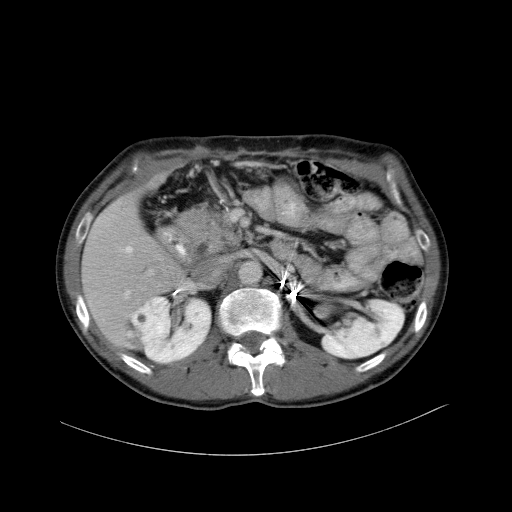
Picture 1: Contrast-enhanced CT (venous phase), axial slice, soft-tissue window.
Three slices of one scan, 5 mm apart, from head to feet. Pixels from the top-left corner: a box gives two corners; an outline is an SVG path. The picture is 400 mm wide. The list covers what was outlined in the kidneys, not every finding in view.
Right renal cyst: 0.9 × 0.8 cm; box x1=136 y1=313 x2=146 y2=323. Right kidney: 6.4 × 5.3 cm; outline M157 297H164L174 304L190 298L205 300L210 308L211 321L204 341L188 355L167 363H158L146 357L133 323L135 310Z. The left kidney is seen (7.0 cm in long axis); outline M370 299L387 300L395 302L403 309L404 321L396 338L387 346L368 356L346 359L326 352L321 345L323 327L339 320L341 312L352 302Z.
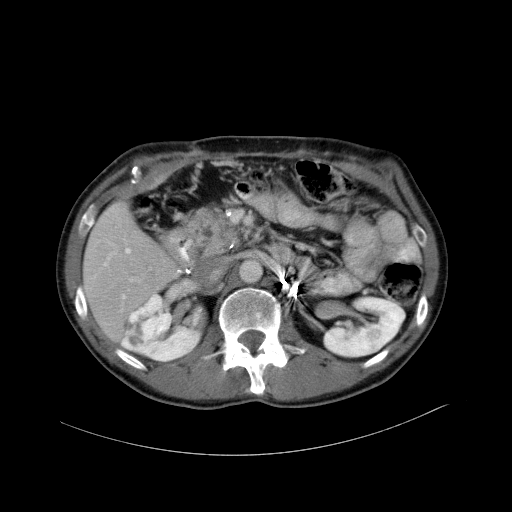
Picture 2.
Right renal cyst: 0.8 × 0.6 cm; box x1=137 y1=316 x2=146 y2=323. The right kidney is seen (6.7 × 5.2 cm); outline M156 296L170 301L172 309L180 305L186 310L185 316L196 306H201L204 310V324L199 343L188 353L168 361H158L128 347L126 341L127 337L136 338L137 327L147 319L139 315L134 319L133 313Z. Left kidney: 6.9 × 4.5 cm; outline M371 296L393 300L404 310L405 318L396 336L370 354L345 357L330 351L324 345L325 329L335 321L345 318H331L334 311L356 298Z.
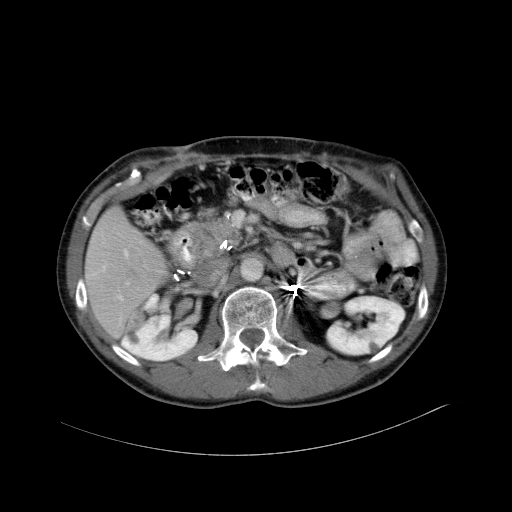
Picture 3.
The picture shows the right kidney, 5.8 × 4.8 cm; outline M151 300H166L172 312L177 307L185 315L192 316L198 336L193 347L177 357L162 361L135 354L126 347L124 339L125 336L133 335L147 318L143 308Z. The left kidney is seen (6.7 × 4.5 cm); outline M368 295L396 301L403 307L405 317L396 335L380 347L370 341L367 345L371 353L346 355L326 344L325 333L335 320L349 319L342 311L335 317L332 316L333 310L347 300Z.